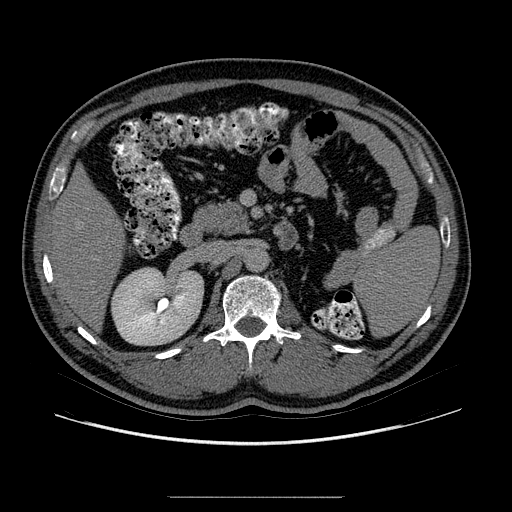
Picture 1: Axial slice of a delayed-phase CT, soft-tissue window, mean of 5 thin slices.
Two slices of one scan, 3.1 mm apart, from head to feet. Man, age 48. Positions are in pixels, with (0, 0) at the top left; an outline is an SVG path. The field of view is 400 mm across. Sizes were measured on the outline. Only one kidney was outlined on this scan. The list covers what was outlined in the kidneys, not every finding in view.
FINDINGS: Right kidney: 7.9 × 6.3 cm; outline M144 267L155 268L165 275L170 272L177 273L184 270L198 272L204 282L202 306L195 321L178 338L160 345L142 346L130 343L120 335L112 317L111 300L118 283L125 277Z.
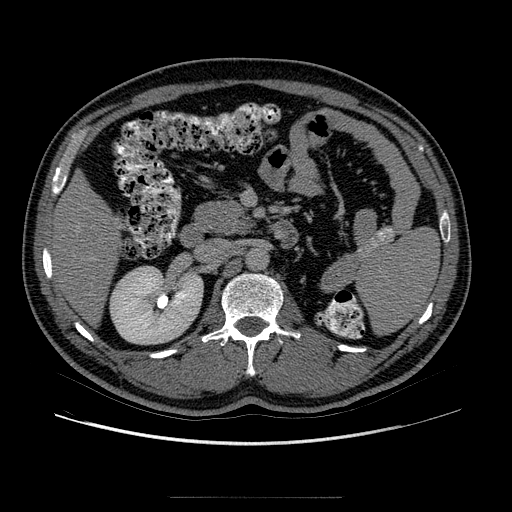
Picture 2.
FINDINGS: The right kidney is seen (7.8 × 6.4 cm); outline M153 266L164 276L170 271L181 274L188 271L201 277L204 291L199 311L178 337L162 343L141 345L126 341L116 330L109 311L110 297L120 278L137 267Z.